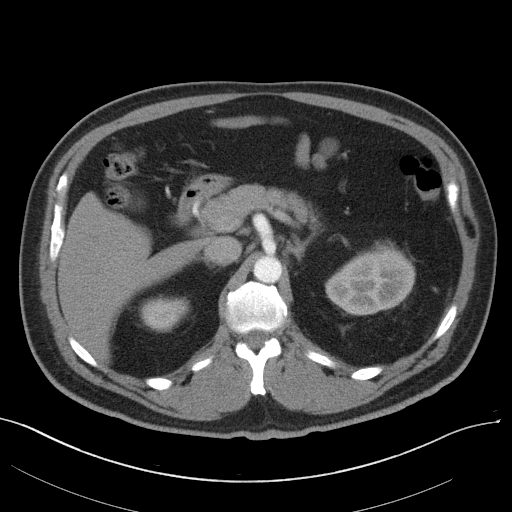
Contrast-enhanced CT, axial slice, soft-tissue window.
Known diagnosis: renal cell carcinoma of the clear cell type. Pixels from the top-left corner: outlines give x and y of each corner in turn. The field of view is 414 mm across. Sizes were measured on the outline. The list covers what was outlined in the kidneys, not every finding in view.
| Finding | Details | Position |
|---|---|---|
| Right kidney | 4.2 cm in long axis | <outline>160 295 164 297 185 297 188 301 189 310 185 317 171 330 157 331 143 324 139 315 139 308 144 301</outline> |
| Left kidney | 7.5 × 5.4 cm | <outline>389 241 403 251 415 269 414 283 403 300 376 313 347 313 327 298 325 285 329 276 358 253 371 249 375 242</outline> |